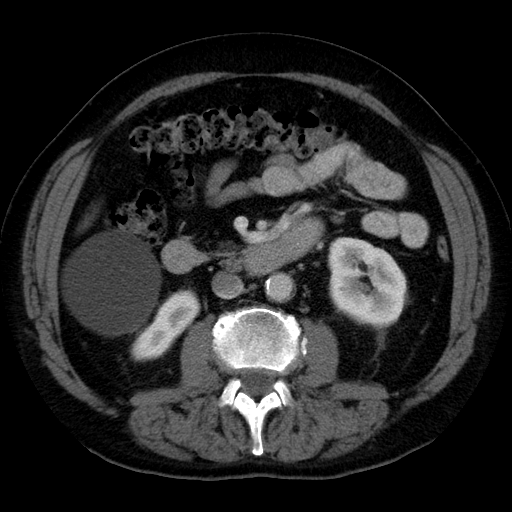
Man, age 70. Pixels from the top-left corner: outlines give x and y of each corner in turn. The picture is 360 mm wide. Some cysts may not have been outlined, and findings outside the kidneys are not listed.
FINDINGS:
1. The picture shows a right renal cyst, 76 × 70 mm, about 5 HU; <outline>116 229 129 232 148 246 159 264 160 283 157 303 145 325 130 333 110 336 85 325 72 314 64 299 62 278 68 259 84 241 101 232</outline>.
2. Right kidney: about 175 HU; <outline>179 290 193 291 199 308 192 323 161 356 143 362 134 361 129 350 136 332 151 321 158 307 171 293</outline>.
3. Left kidney: 72 × 54 mm; <outline>342 237 361 239 383 248 393 257 404 274 407 293 406 303 394 323 386 326 357 323 334 305 328 293 331 272 327 261 328 250 333 240</outline>.
Venous-phase CT, axial slice, soft-tissue window (W 450, L 110).